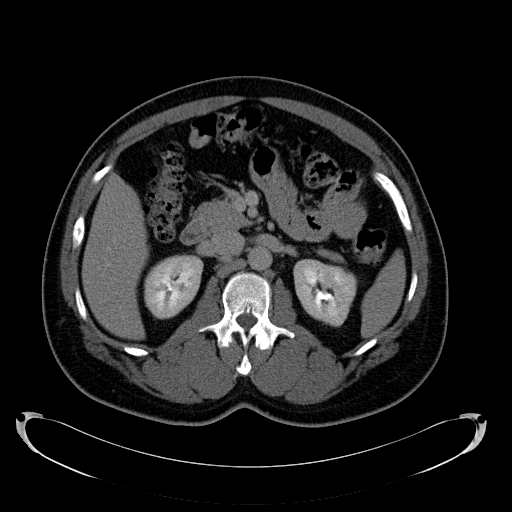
Contrast-enhanced CT, axial slice, soft-tissue window (W 450, L 110).
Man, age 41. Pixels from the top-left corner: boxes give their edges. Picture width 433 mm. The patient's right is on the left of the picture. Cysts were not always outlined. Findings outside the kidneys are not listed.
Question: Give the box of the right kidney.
Answer: Box (left=144, top=254, right=203, bottom=319), 64 × 45 mm, averaging 160 HU.
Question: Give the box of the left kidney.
Answer: Box (left=293, top=258, right=356, bottom=326), 66 × 53 mm, averaging 155 HU.